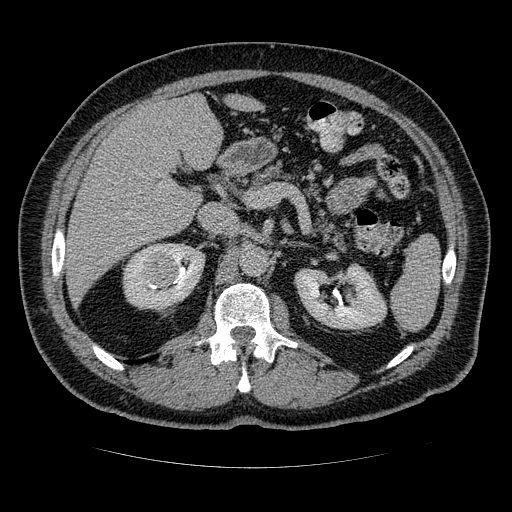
Delayed-phase CT, axial slice, soft-tissue window (W 350, L 50).
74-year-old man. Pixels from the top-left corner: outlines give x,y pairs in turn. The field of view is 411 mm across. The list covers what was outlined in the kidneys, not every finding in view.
| Finding | Details | Position |
|---|---|---|
| Tumor in the upper pole of the right kidney | 33 mm in long axis, averaging 85 HU | outline (152,249,162,249,169,251,177,258,180,266,178,278,171,285,164,288,159,288,148,283,140,275,142,261,147,253) |
| Right kidney | averaging 115 HU | outline (159,243,182,243,205,253,201,277,192,292,176,305,157,311,139,309,126,300,122,287,123,268,137,251) |
| Left kidney | 81 mm in long axis, mean 110 HU | outline (350,264,358,264,374,279,386,303,386,315,381,322,361,330,325,325,310,316,303,305,293,282,295,273,302,268,324,271,330,277) |
The tumor in the upper pole of the right kidney proved to be renal cell carcinoma of the clear cell type.